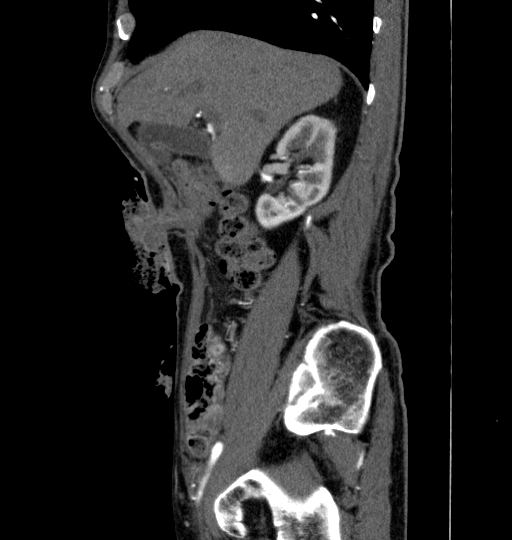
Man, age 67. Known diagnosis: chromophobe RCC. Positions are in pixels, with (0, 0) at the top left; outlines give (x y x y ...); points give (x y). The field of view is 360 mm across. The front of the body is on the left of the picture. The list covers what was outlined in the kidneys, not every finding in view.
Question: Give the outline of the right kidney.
Answer: Outline (314 115 330 120 336 132 329 189 322 199 293 220 270 229 264 228 256 218 255 207 258 196 272 191 282 176 275 170 275 164 279 161 275 157 278 140 289 126 305 116).
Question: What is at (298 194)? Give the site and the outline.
Answer: Region outlined for the mass in the right kidney; outline (296 180 306 180 314 186 313 194 303 204 299 204 301 202 299 200 293 198 290 190 291 184).
Arterial-phase CT, sagittal reformat, soft-tissue window (W 450, L 110).